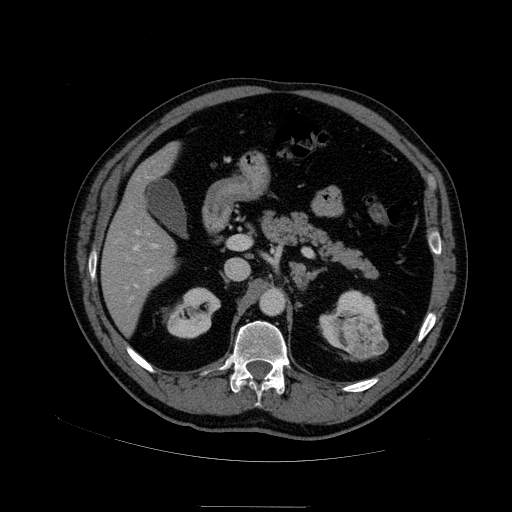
TECHNIQUE: Axial slice of a contrast-enhanced CT, soft-tissue window.
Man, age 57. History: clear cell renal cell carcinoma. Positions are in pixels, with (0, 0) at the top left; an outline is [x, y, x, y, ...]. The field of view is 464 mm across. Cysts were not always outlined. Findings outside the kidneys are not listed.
FINDINGS:
1. The picture shows the right kidney, 5.5 × 4.0 cm; outline [195, 287, 203, 287, 211, 291, 220, 302, 218, 309, 213, 312, 210, 327, 194, 338, 181, 338, 171, 334, 166, 327, 164, 312, 172, 307, 185, 292].
2. The left kidney is seen; outline [352, 289, 371, 296, 379, 318, 364, 312, 342, 320, 338, 340, 348, 353, 334, 347, 320, 332, 319, 318, 320, 314, 333, 309, 343, 291].
3. Left renal mass: 4.7 cm in long axis; outline [363, 313, 376, 315, 380, 320, 380, 333, 383, 338, 387, 343, 384, 350, 377, 357, 357, 360, 350, 355, 339, 341, 342, 321, 346, 318].